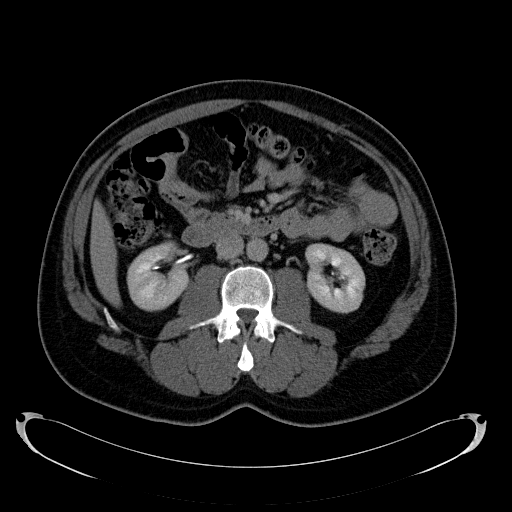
Picture 1: Axial slice of a contrast-enhanced CT, soft-tissue window.
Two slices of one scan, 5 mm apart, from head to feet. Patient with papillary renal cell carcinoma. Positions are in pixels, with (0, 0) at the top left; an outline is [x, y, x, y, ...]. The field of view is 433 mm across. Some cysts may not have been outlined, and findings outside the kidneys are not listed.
[{"finding": "right kidney", "details": "65 × 52 mm", "outline": "[166, 240, 174, 240, 188, 263, 187, 286, 166, 308, 151, 311, 141, 309, 130, 298, 126, 279, 128, 267, 146, 248]"}, {"finding": "left kidney", "details": "68 × 49 mm", "outline": "[312, 243, 325, 243, 346, 250, 356, 259, 364, 272, 365, 280, 363, 299, 357, 309, 347, 313, 339, 313, 327, 309, 314, 299, 306, 284, 309, 267, 304, 254, 306, 247]"}]
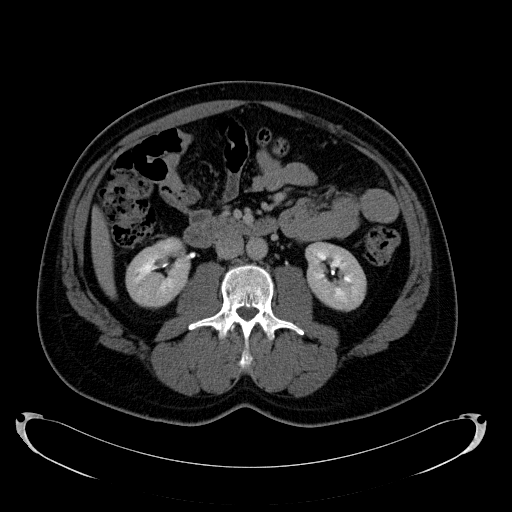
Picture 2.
[{"finding": "right kidney", "details": "66 mm in long axis", "outline": "[169, 236, 178, 238, 184, 243, 191, 264, 184, 287, 173, 300, 159, 308, 151, 309, 138, 305, 130, 297, 125, 284, 127, 266, 145, 247]"}, {"finding": "left kidney", "details": "68 × 48 mm", "outline": "[324, 241, 343, 247, 356, 257, 364, 271, 366, 289, 363, 301, 355, 309, 347, 311, 332, 309, 311, 292, 306, 278, 308, 264, 304, 254, 308, 245]"}]